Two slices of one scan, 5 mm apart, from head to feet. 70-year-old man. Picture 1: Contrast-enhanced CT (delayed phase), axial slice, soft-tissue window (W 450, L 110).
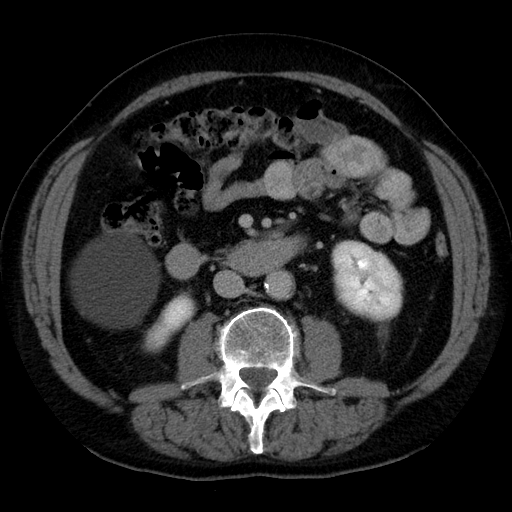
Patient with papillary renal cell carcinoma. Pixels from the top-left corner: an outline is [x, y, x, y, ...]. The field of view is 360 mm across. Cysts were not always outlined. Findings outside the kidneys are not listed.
- Right kidney: outline [178, 293, 189, 293, 196, 305, 193, 318, 174, 335, 160, 352, 150, 353, 143, 351, 142, 344, 144, 334, 155, 322, 164, 304]
- Left kidney: 6.8 cm in long axis; outline [343, 240, 364, 242, 385, 254, 394, 264, 403, 283, 402, 305, 397, 317, 388, 321, 373, 322, 350, 313, 337, 302, 334, 291, 331, 253, 337, 242]
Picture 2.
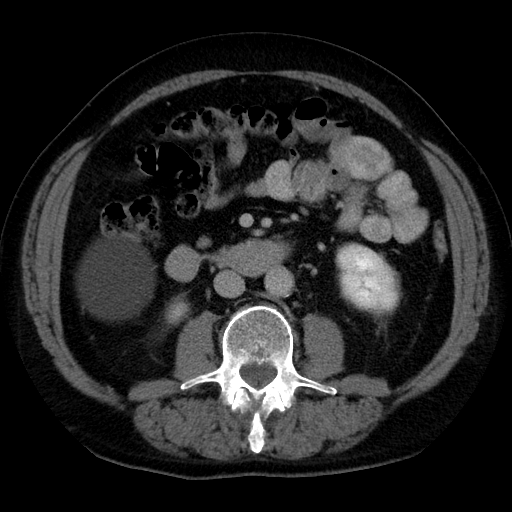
- Right kidney: 2.3 × 1.6 cm, about 80 HU; outline [175, 300, 185, 300, 189, 305, 188, 315, 175, 325, 167, 326, 164, 322, 164, 312, 167, 304]
- Left kidney: 6.1 × 4.2 cm; outline [355, 242, 381, 253, 396, 270, 400, 298, 393, 313, 374, 316, 353, 307, 341, 298, 335, 262, 339, 245]